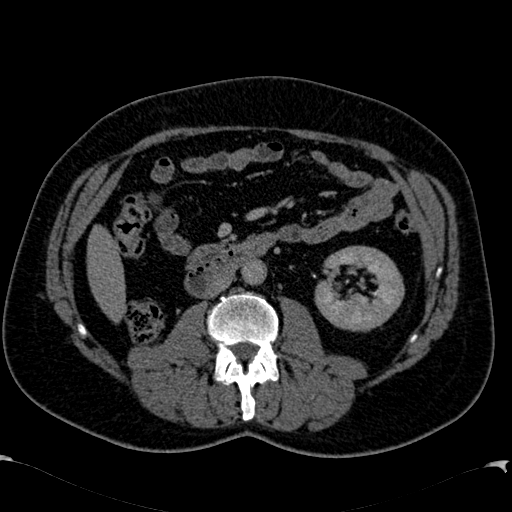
Picture 1: Axial slice of a delayed-phase CT, soft-tissue window, mean of 3 thin slices.
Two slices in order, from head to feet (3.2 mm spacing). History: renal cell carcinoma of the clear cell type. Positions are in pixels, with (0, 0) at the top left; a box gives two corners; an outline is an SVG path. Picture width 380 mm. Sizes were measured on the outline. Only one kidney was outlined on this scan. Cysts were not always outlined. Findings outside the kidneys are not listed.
- Left kidney (part 1 of 3): 4 mm in long axis; box x1=345 y1=279 x2=349 y2=283
- Left kidney (part 2 of 3): 68 × 64 mm; outline M350 246H365L385 253L394 262L404 286L402 300L394 313L381 325L366 331L334 326L322 315L314 300L316 285L326 278L322 272L324 260L331 254Z
- Left kidney (part 3 of 3): 10 × 6 mm; box x1=357 y1=277 x2=365 y2=289
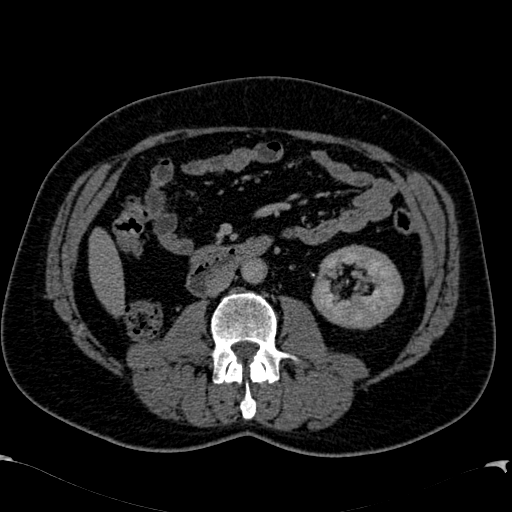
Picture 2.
- Left kidney: 69 × 63 mm; outline M352 245H362L384 254L394 265L403 286L401 299L394 311L368 328L347 327L328 320L315 308L311 298L321 261L328 254Z
- Outer part of the left renal mass: 4 × 4 mm; box x1=376 y1=305 x2=380 y2=309